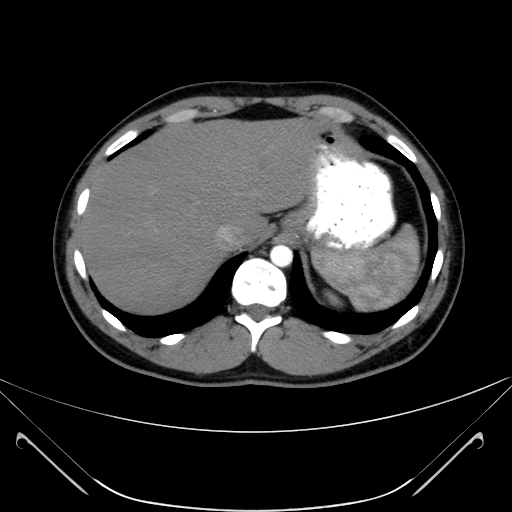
Picture 1: Arterial-phase CT, axial slice, soft-tissue window (W 350, L 50), mean of 3 thin slices.
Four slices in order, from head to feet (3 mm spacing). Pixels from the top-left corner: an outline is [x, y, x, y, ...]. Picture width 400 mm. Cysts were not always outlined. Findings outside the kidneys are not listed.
Left kidney: 1.5 × 0.7 cm; outline [325, 292, 329, 292, 334, 294, 340, 301, 340, 304, 331, 303, 325, 296].
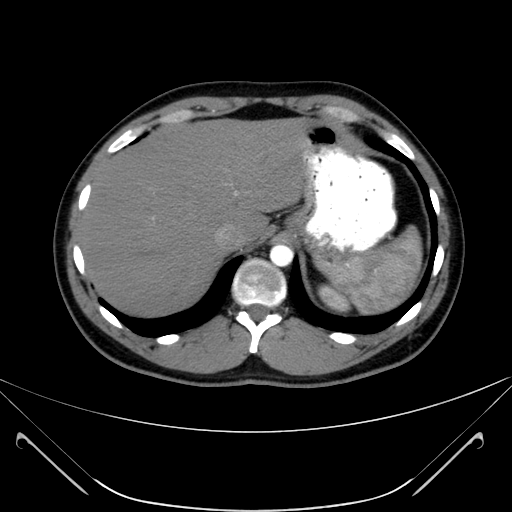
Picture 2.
The picture shows the left kidney, 3.0 × 1.6 cm; outline [323, 285, 328, 285, 346, 295, 349, 300, 349, 309, 344, 312, 340, 312, 333, 310, 327, 306, 318, 294, 318, 289, 319, 287].
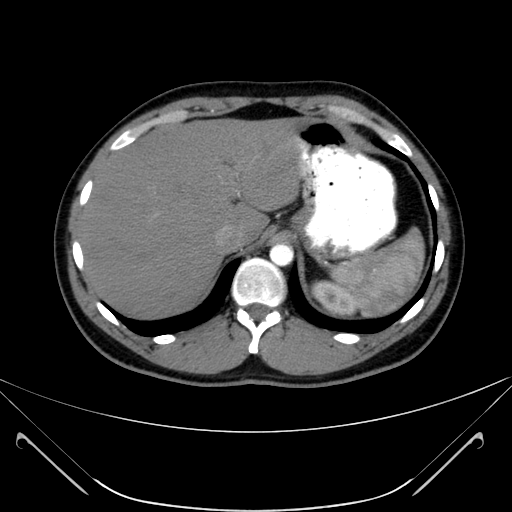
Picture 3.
Left kidney: 4.0 cm in long axis; outline [325, 280, 344, 289, 352, 295, 357, 307, 355, 313, 348, 316, 331, 314, 313, 298, 311, 294, 311, 286, 316, 281].
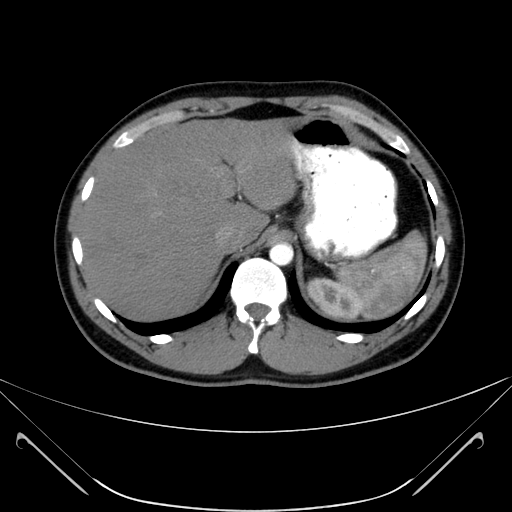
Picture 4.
The left kidney is seen (4.8 × 2.9 cm); outline [315, 277, 323, 277, 349, 286, 362, 302, 361, 312, 349, 321, 326, 316, 307, 293, 308, 281].